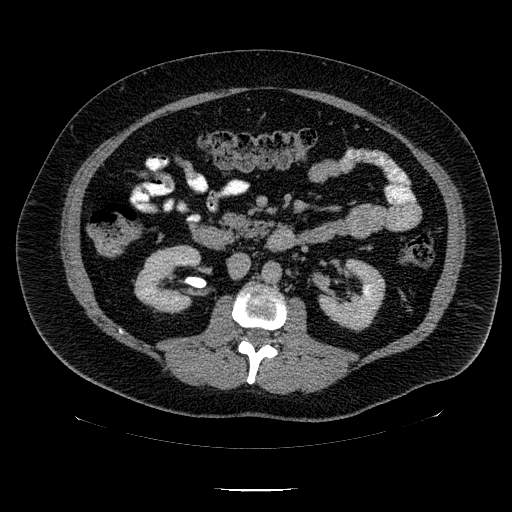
Picture 1: Contrast-enhanced CT, axial slice, soft-tissue window (W 360, L 60).
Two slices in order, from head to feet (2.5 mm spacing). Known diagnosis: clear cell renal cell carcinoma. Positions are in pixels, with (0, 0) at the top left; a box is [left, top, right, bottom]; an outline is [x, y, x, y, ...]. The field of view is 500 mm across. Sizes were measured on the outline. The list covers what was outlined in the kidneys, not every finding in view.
Right kidney: 76 × 62 mm, about 115 HU; outline [179, 245, 194, 248, 200, 254, 201, 271, 188, 266, 177, 266, 173, 270, 175, 276, 172, 282, 163, 286, 165, 289, 187, 289, 188, 285, 181, 283, 179, 280, 189, 276, 199, 277, 196, 292, 190, 296, 190, 306, 179, 312, 165, 312, 138, 299, 135, 294, 135, 280, 145, 260, 151, 254, 166, 247]. The picture shows the left kidney (part 1 of 2), 8 × 5 mm; box [333, 279, 340, 283]. The picture shows the left kidney (part 2 of 2), averaging 100 HU; outline [349, 259, 361, 260, 375, 267, 385, 284, 382, 303, 372, 322, 359, 331, 341, 326, 330, 319, 320, 308, 318, 300, 319, 294, 323, 293, 320, 288, 327, 276, 331, 279, 329, 287, 337, 297, 349, 300, 346, 297, 346, 288, 351, 292, 360, 293, 361, 284, 356, 277, 346, 278, 337, 270, 338, 265, 343, 266].
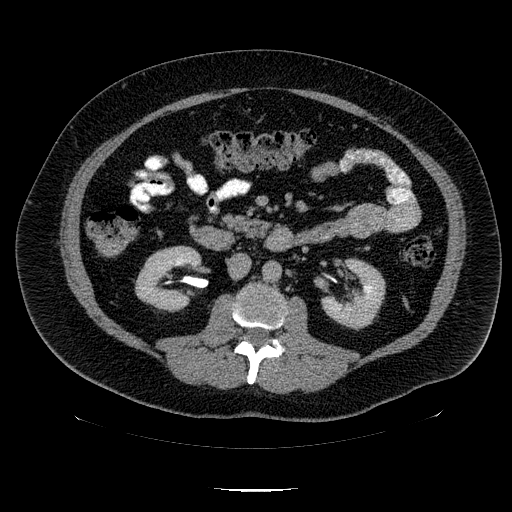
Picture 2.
The picture shows the right kidney (part 1 of 2), 74 × 61 mm, about 120 HU; outline [167, 247, 191, 247, 200, 255, 201, 272, 183, 266, 174, 267, 170, 271, 173, 275, 173, 282, 163, 286, 168, 290, 191, 290, 193, 295, 190, 296, 187, 306, 172, 312, 158, 309, 138, 299, 135, 292, 135, 281, 151, 254]. Right kidney (part 2 of 2): 21 mm in long axis; outline [184, 275, 196, 275, 199, 278, 196, 287, 182, 283, 178, 280]. Left kidney: 71 mm in long axis; outline [349, 258, 356, 258, 372, 265, 379, 270, 385, 281, 385, 293, 378, 312, 372, 323, 360, 329, 344, 326, 332, 319, 322, 309, 320, 301, 328, 294, 322, 288, 331, 275, 337, 282, 335, 283, 329, 280, 330, 292, 339, 300, 348, 300, 344, 296, 347, 292, 344, 285, 345, 280, 337, 273, 337, 270, 341, 262].